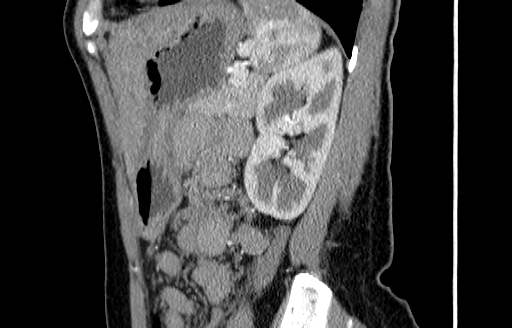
Sagittal reformat of a contrast-enhanced CT (arterial phase), soft-tissue window.
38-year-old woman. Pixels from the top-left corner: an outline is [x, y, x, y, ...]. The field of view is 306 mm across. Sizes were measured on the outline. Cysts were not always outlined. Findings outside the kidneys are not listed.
The picture shows the left kidney, 108 mm in long axis; outline [335, 48, 341, 59, 339, 106, 329, 154, 303, 212, 290, 220, 260, 212, 253, 205, 245, 186, 245, 165, 258, 137, 258, 96, 267, 79, 278, 71, 290, 69, 320, 52].